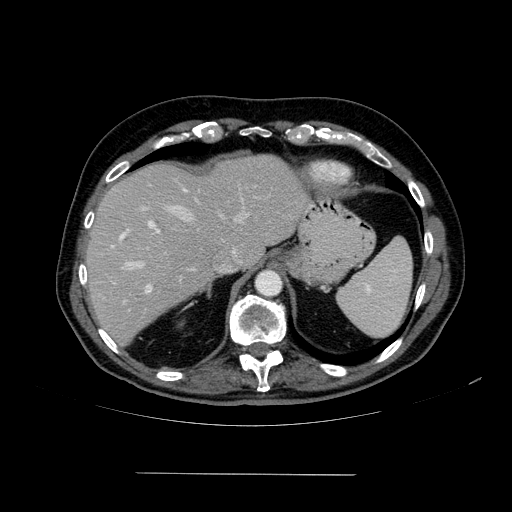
Picture 1: Axial slice of a contrast-enhanced CT, soft-tissue window (W 400, L 90).
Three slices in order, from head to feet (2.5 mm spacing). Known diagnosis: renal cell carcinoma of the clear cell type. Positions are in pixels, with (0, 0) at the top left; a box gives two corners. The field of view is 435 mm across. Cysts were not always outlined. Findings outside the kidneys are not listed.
The picture shows the right kidney, 8 × 5 mm; box x1=177 y1=321 x2=184 y2=327.
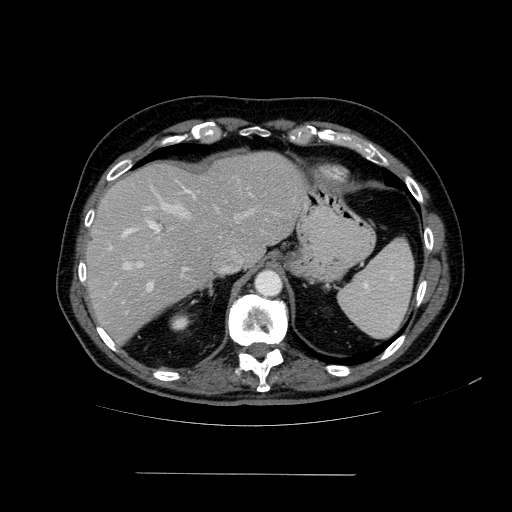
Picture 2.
Right kidney: 19 × 15 mm, about 120 HU; box x1=170 y1=313 x2=191 y2=330.
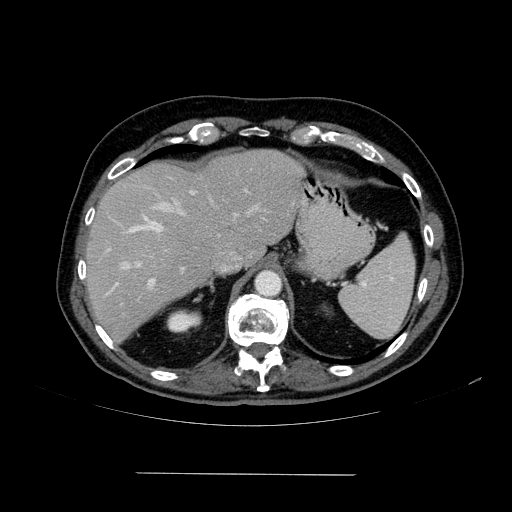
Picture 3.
Right kidney: 32 mm in long axis; box x1=166 y1=309 x2=202 y2=333.